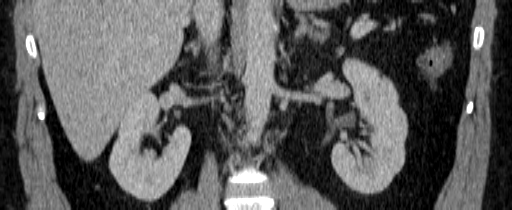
Contrast-enhanced CT, coronal reformat, soft-tissue window (W 350, L 50).
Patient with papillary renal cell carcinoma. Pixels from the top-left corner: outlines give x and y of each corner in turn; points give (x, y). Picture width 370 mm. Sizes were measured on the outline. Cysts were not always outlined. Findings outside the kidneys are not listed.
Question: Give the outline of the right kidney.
Answer: <outline>147 91 158 98 165 94 170 105 168 109 161 111 156 131 143 136 140 151 154 152 157 156 160 156 168 136 180 124 188 128 191 139 180 173 168 190 159 198 151 201 137 198 122 189 109 167 109 158 121 119 132 102</outline>.
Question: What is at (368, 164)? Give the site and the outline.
Answer: Left kidney, 100 × 57 mm; <outline>347 58 364 61 389 78 407 120 403 165 380 192 358 192 342 181 332 164 333 146 342 138 346 138 351 151 355 149 361 155 366 154 369 144 366 119 355 104 353 88 342 67</outline>.